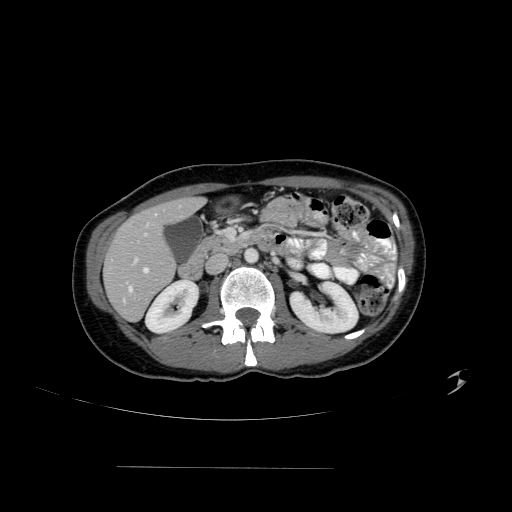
Picture 1: Axial slice of a contrast-enhanced CT (venous phase), soft-tissue window (W 400, L 90).
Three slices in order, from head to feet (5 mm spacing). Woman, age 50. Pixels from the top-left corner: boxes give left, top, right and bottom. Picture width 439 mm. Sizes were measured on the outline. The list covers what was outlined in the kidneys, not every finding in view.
FINDINGS:
1. The right kidney is seen (57 × 35 mm); <box>144 280 199 333</box>.
2. The left kidney is seen (63 × 44 mm, averaging 200 HU); <box>290 281 358 333</box>.
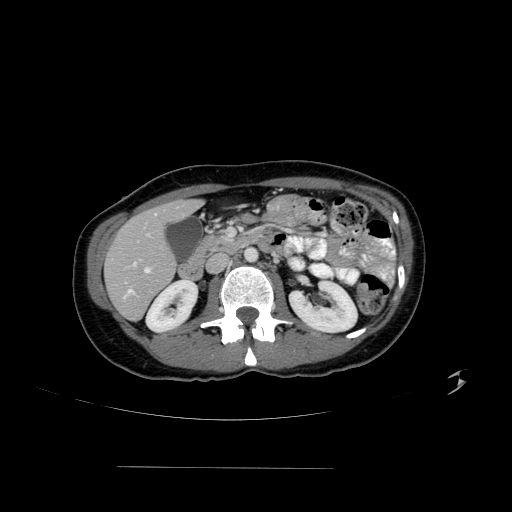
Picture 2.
FINDINGS:
1. The picture shows the right kidney, 56 mm in long axis; <box>145 280 198 332</box>.
2. Left kidney: 63 × 44 mm, about 205 HU; <box>289 281 357 332</box>.
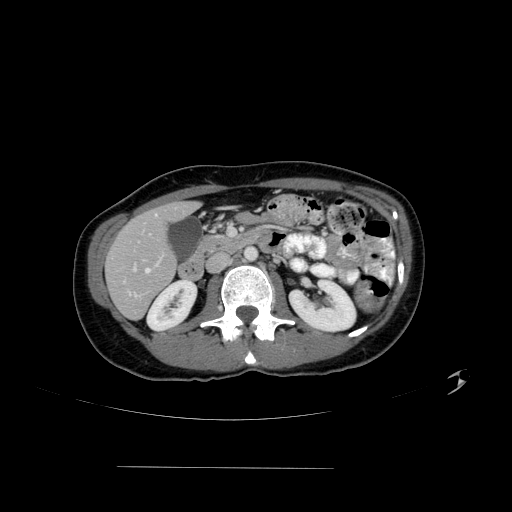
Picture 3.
FINDINGS:
1. The right kidney is seen (55 × 32 mm); <box>146 280 197 331</box>.
2. The picture shows the left kidney, 62 × 43 mm; <box>289 279 356 331</box>.